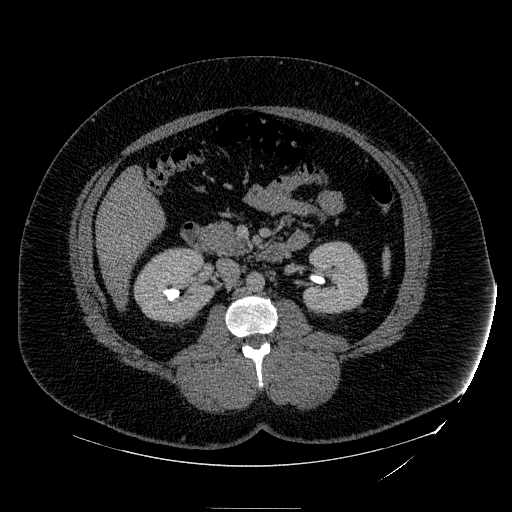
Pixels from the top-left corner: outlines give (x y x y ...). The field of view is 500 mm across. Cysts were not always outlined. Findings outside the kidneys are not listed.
- Right kidney: 82 × 70 mm; outline (184 247 203 256 210 278 206 283 213 287 213 296 192 319 173 323 151 319 142 312 135 300 135 280 152 257 170 248)
- Left kidney: 76 × 64 mm; outline (332 241 346 242 359 254 365 264 368 291 359 306 336 313 313 312 307 309 303 301 303 292 306 287 302 284 303 281 309 281 307 278 311 272 306 268 311 266 309 255 321 244)
Axial slice of a contrast-enhanced CT, soft-tissue window (W 400, L 90).